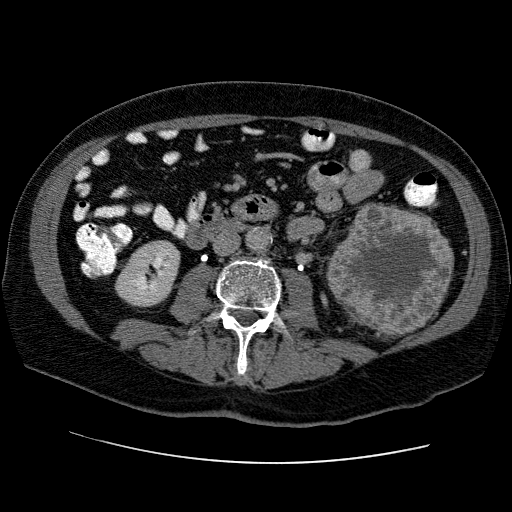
Axial slice of a delayed-phase CT, soft-tissue window (W 450, L 110).
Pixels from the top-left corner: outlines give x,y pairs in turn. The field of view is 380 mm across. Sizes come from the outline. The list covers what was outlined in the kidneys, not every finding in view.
| Finding | Details | Position |
|---|---|---|
| Right kidney | 56 mm in long axis, mean 160 HU | outline (155,240,166,240,179,254,177,273,169,293,152,305,139,306,128,303,116,292,117,277,137,249) |
| Left renal mass | 102 × 96 mm, mean 65 HU | outline (372,202,394,205,426,214,448,238,453,254,452,278,435,316,414,330,390,337,359,323,355,314,335,300,326,278,328,261,336,246,346,238,360,208) |
The left renal mass proved to be renal cell carcinoma of the clear cell type.